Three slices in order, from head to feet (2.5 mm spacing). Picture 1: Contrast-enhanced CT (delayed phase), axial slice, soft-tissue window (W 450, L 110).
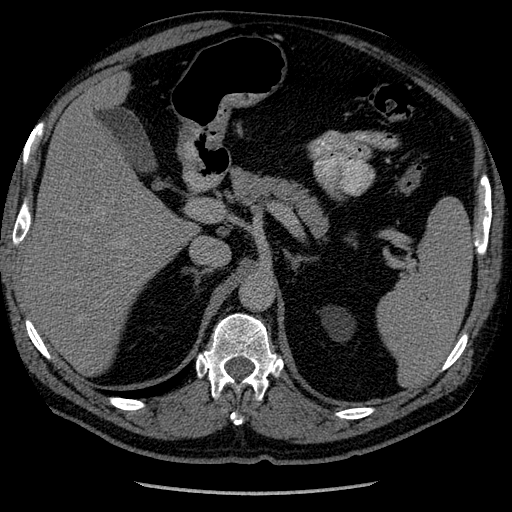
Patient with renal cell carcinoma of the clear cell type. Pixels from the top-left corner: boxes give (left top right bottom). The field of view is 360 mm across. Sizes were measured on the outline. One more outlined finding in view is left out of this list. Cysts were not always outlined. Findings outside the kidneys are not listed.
- Cyst in the upper pole of the left kidney: 28 mm in long axis, mean 0 HU; box (321 306 354 341)
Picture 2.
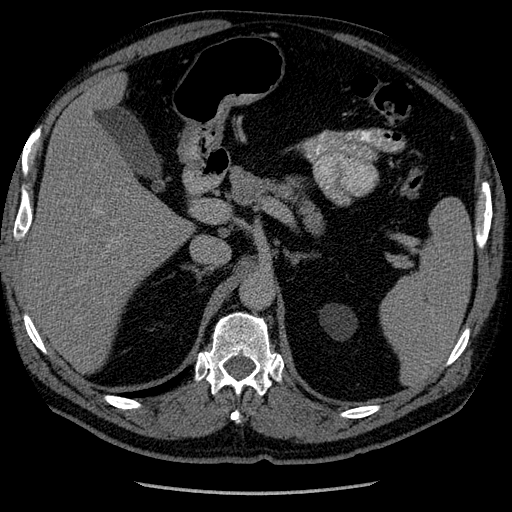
- Cyst in the upper pole of the left kidney: 28 × 24 mm, about 0 HU; box (320 303 356 340)
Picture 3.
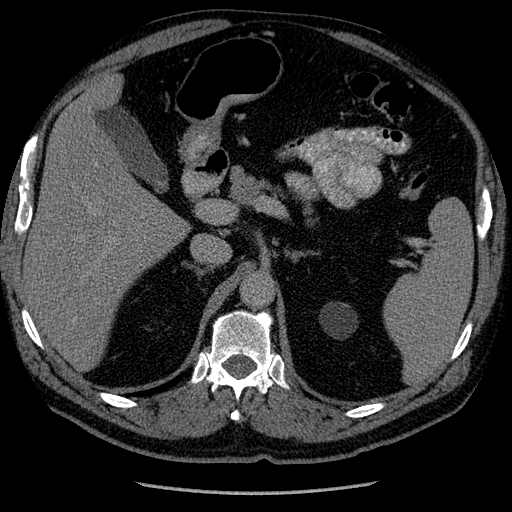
- Cyst in the upper pole of the left kidney: 28 × 25 mm, averaging 0 HU; box (319 302 357 339)